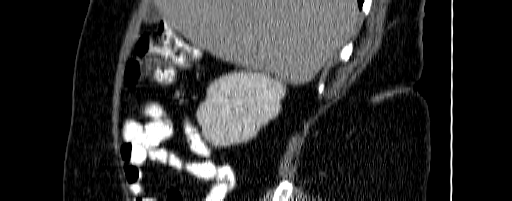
Sagittal reformat of a contrast-enhanced CT (delayed phase), soft-tissue window (W 400, L 90).
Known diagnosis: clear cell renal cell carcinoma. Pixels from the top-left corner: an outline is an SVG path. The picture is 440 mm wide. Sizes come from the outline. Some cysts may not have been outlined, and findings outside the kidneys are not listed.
- Right kidney: 8.4 cm in long axis, mean 155 HU; outline M236 70H254L267 73L285 84L279 112L249 141L217 148L204 139L196 111L206 98L211 82L219 76Z